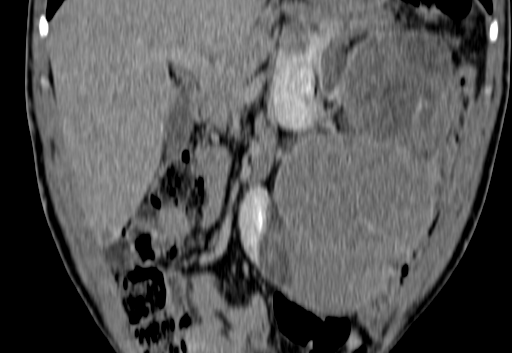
Coronal reformat of a contrast-enhanced CT (delayed phase), soft-tissue window (W 300, L 70).
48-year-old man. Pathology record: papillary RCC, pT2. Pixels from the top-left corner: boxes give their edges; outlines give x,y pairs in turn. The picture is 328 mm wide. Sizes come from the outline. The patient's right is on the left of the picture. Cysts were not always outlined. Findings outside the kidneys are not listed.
- Left kidney (part 1 of 3): 53 mm in long axis; outline (260,184,271,194,272,210,260,234,258,259,255,266,242,247,238,216,240,203,245,194,254,185)
- Left kidney (part 2 of 3): 60 mm in long axis; outline (321,44,323,47,319,73,322,88,338,103,338,112,334,115,335,126,303,132,290,131,276,121,270,103,277,56,279,53,287,58,306,58)
- Left kidney (part 3 of 3): box (left=324, top=35, right=329, bottom=43)
- Tumor in the left kidney: 196 mm in long axis; outline (289,20,308,22,316,33,329,34,342,31,349,37,344,42,345,50,354,41,353,37,378,25,425,29,445,38,451,51,453,75,459,82,463,109,451,128,449,138,450,142,440,162,441,173,447,182,437,201,436,212,427,228,425,239,410,251,402,262,392,263,384,269,383,282,373,291,371,297,349,315,322,317,289,300,279,288,262,278,256,266,261,234,273,211,272,194,282,155,305,132,312,129,339,127,339,103,333,96,324,91,321,78,322,44,318,45,305,57,287,57,279,52,277,35,282,23)